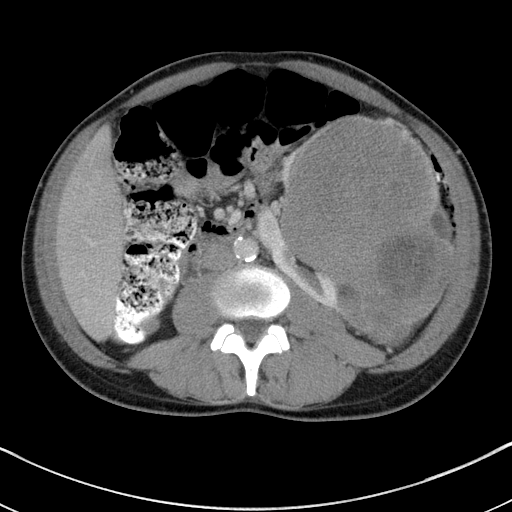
Picture 1: Contrast-enhanced CT (venous phase), axial slice, soft-tissue window.
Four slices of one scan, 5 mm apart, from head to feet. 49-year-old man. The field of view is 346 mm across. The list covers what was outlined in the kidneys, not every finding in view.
Left kidney. Tumor in the left kidney: 159 × 111 mm.
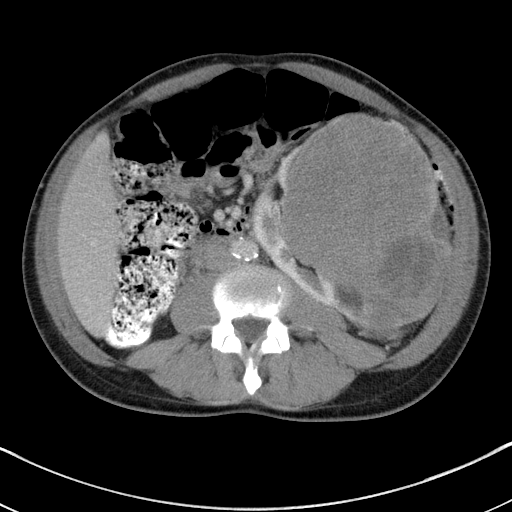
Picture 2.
The picture shows the left kidney (part 1 of 2). The picture shows the left kidney (part 2 of 2). The picture shows a tumor in the left kidney, 153 mm in long axis.
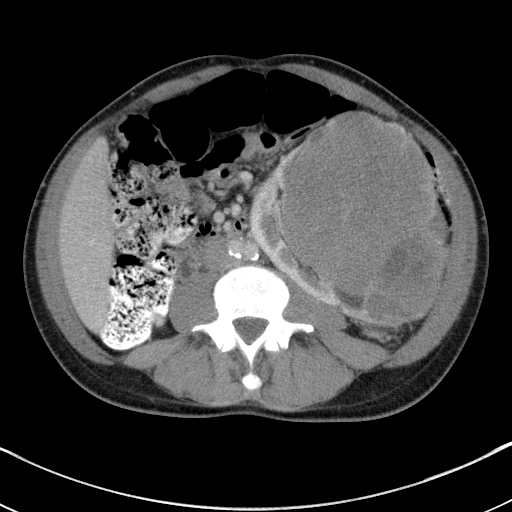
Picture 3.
The picture shows the left kidney. The picture shows a tumor in the left kidney, 150 mm in long axis.
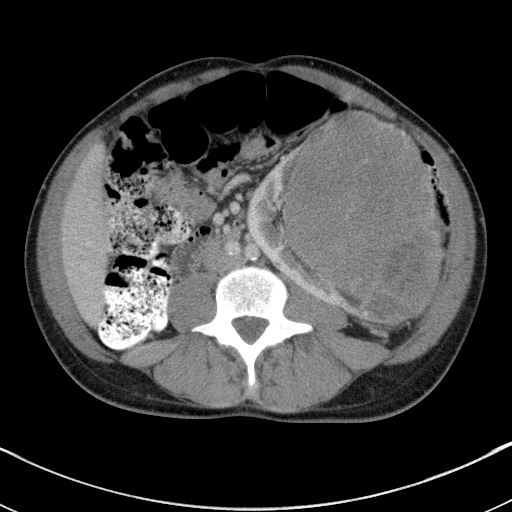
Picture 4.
The picture shows the left kidney. Tumor in the left kidney: 148 mm in long axis.
Tissue diagnosis of the tumor in the left kidney: papillary RCC.